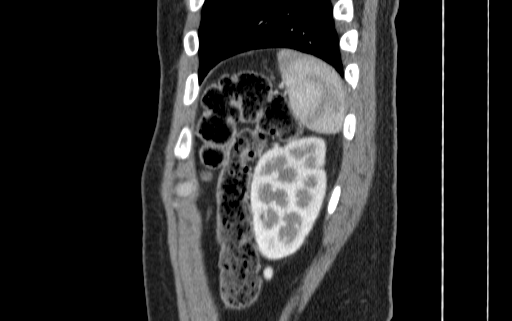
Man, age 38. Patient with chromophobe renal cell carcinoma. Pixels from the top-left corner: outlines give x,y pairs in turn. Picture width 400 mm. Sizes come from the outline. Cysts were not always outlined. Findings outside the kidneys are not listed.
Left kidney: 105 × 60 mm; outline (310,136,323,138,326,186,319,214,296,252,277,260,269,260,257,250,253,235,251,185,254,166,259,157,275,145,283,146,294,139).
Contrast-enhanced CT (arterial phase), sagittal reformat, soft-tissue window (W 400, L 40).